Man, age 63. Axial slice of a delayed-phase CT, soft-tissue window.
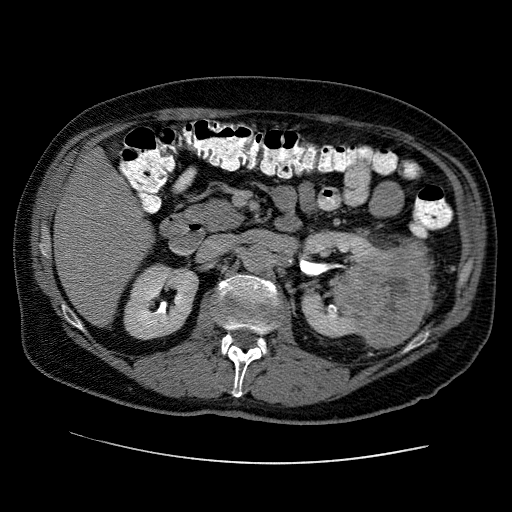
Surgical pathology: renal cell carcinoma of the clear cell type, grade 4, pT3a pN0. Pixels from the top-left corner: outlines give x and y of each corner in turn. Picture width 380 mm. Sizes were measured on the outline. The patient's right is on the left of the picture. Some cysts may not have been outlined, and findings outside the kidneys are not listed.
| Finding | Details | Position |
|---|---|---|
| Right kidney | 6.7 × 5.0 cm | <outline>160 264 172 269 186 269 193 272 197 276 198 285 191 310 180 328 162 337 146 340 135 338 126 331 123 321 124 309 133 283 143 270</outline> |
| Left kidney | – | <outline>323 230 355 233 368 239 372 248 368 253 354 259 344 271 333 268 318 277 320 288 317 290 321 295 328 289 328 280 339 273 332 287 332 300 354 331 333 338 314 331 301 307 303 285 312 278 306 274 304 240 309 234</outline> |
| Mass in the left kidney | 8.8 cm in long axis | <outline>403 237 420 239 429 249 427 254 434 262 428 287 433 304 423 316 417 329 402 343 391 348 373 348 355 333 349 321 339 312 333 299 336 279 354 259 369 253 372 245 381 248 387 245 397 246</outline> |